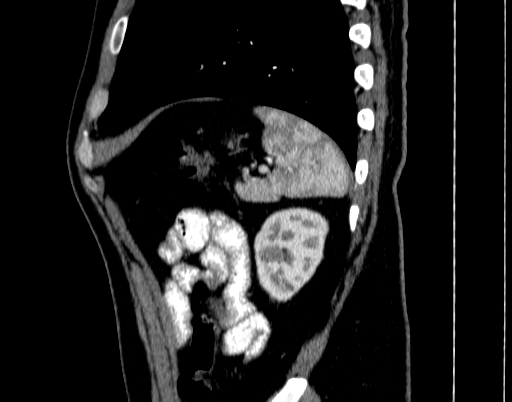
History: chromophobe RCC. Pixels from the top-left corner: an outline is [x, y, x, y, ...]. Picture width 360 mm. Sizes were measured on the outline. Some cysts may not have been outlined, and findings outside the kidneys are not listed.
FINDINGS: Left kidney: 6.9 × 5.0 cm; outline [291, 207, 304, 207, 319, 213, 327, 224, 322, 258, 313, 275, 289, 299, 276, 300, 269, 296, 260, 283, 255, 257, 255, 237, 262, 223, 272, 213].
Contrast-enhanced CT (arterial phase), sagittal reformat, soft-tissue window (W 300, L 70).